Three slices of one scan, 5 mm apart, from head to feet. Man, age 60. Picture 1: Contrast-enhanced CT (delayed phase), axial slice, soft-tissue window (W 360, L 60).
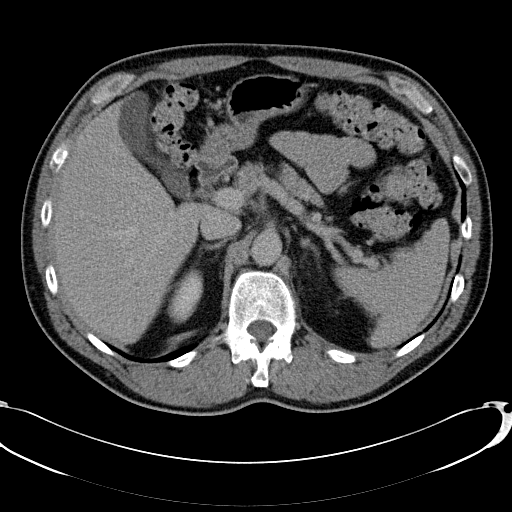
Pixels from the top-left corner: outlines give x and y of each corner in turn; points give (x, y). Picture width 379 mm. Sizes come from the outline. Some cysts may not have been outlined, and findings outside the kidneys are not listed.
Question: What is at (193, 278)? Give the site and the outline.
Answer: Right kidney, 4.3 × 2.1 cm; <outline>195 268 201 272 203 280 201 297 195 310 186 320 175 322 167 312 169 299 178 280</outline>.
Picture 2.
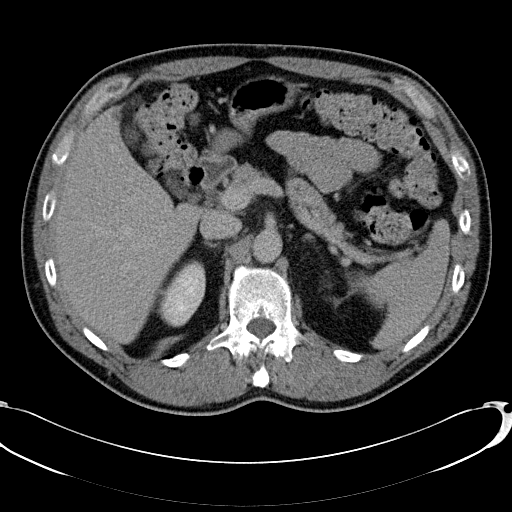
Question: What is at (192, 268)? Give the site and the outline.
Answer: Right kidney, 5.3 × 3.0 cm, mean 115 HU; <outline>190 260 200 261 204 267 206 281 203 299 186 323 179 326 171 326 161 319 157 311 161 294 183 263</outline>.
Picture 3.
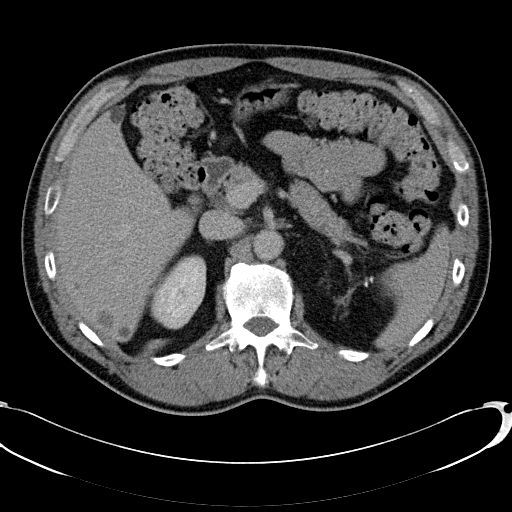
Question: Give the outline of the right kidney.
Answer: <outline>190 254 200 255 206 265 204 297 186 324 175 329 167 328 150 314 152 292 179 257</outline>, 6.0 × 3.6 cm, averaging 120 HU.